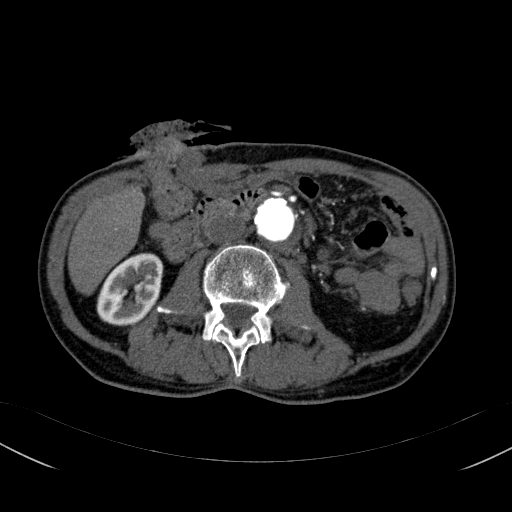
Arterial-phase CT, axial slice, soft-tissue window (W 450, L 110), mean of 3 thin slices.
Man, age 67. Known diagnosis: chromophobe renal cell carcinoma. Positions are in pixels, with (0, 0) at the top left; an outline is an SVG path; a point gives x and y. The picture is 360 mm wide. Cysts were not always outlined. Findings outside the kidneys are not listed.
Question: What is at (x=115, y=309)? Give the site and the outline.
Answer: Right kidney, 60 × 39 mm; outline M148 253L158 256L162 264L158 298L147 314L131 324L118 325L101 320L97 313L98 295L112 269L134 255Z.